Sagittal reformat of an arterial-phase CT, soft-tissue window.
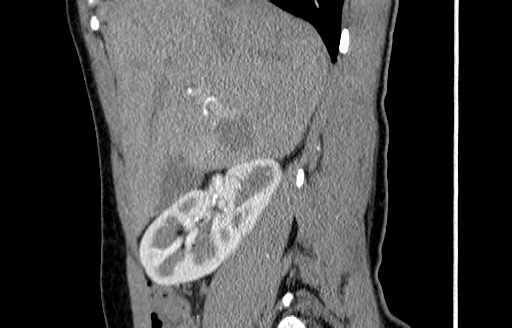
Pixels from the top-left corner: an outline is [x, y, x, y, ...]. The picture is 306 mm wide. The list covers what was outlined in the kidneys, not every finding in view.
FINDINGS: The right kidney is seen; outline [251, 159, 273, 159, 279, 163, 282, 174, 279, 187, 251, 231, 215, 271, 197, 281, 177, 285, 154, 283, 148, 277, 139, 257, 140, 242, 147, 227, 164, 209, 189, 190, 206, 187, 233, 165].